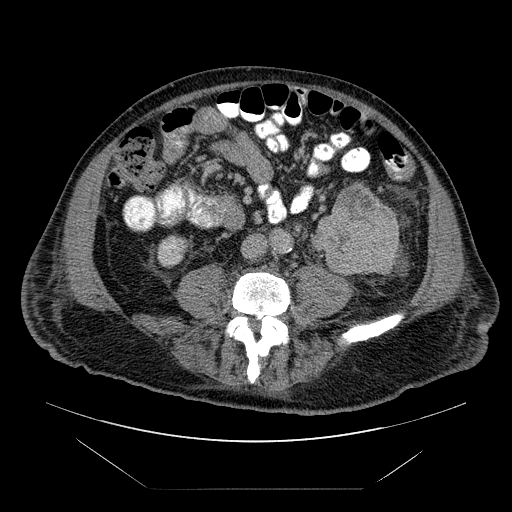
Picture 1: Contrast-enhanced CT, axial slice, soft-tissue window (W 360, L 60).
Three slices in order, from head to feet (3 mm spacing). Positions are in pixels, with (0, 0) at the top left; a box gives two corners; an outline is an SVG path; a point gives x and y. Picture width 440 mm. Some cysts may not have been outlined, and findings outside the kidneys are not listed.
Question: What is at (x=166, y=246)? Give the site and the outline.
Answer: Right kidney, 3.2 cm in long axis, mean 105 HU; outline M176 234L187 239L188 247L181 262L168 268L162 266L159 263L157 258V247L162 238L168 235Z.
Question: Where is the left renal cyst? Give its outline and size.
Answer: Outline M353 182L365 183L381 202L394 211L399 228V242L409 263L408 275L405 277L392 271L385 275L375 272L347 276L334 272L326 264L324 251L312 246L311 239L319 220L330 214L340 190Z, 9.4 × 7.4 cm.
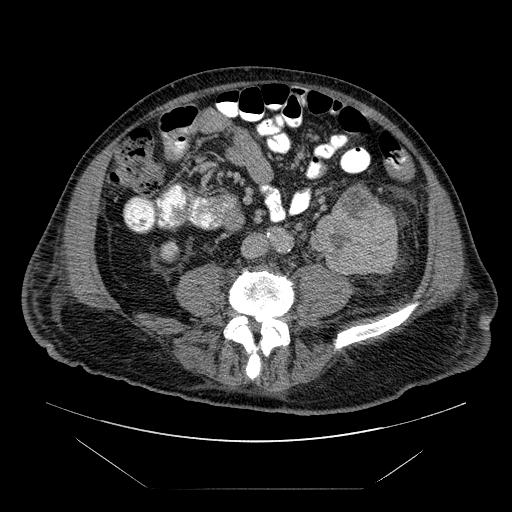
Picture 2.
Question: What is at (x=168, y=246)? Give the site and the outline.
Answer: Right kidney, 2.1 × 1.6 cm, about 90 HU; outline M170 239H173L179 248V251L177 258L173 261L169 262L162 260L160 252L162 244Z.
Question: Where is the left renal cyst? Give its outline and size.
Answer: Outline M356 183L364 185L393 212L397 228L398 253L407 263L403 266L404 270L394 267L386 274L347 275L330 269L326 265L323 253L312 248L310 240L319 219L331 212L340 194L348 187Z, 8.7 × 7.2 cm.
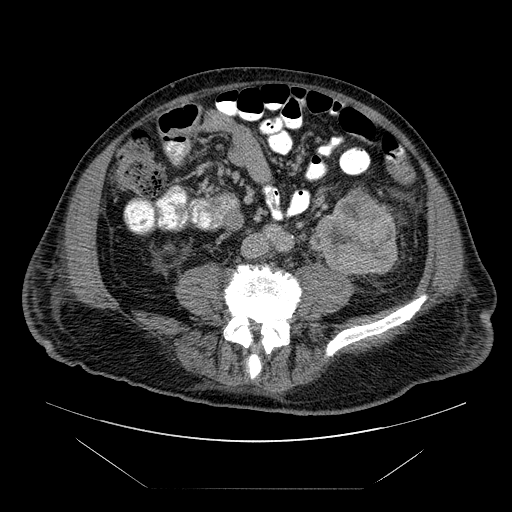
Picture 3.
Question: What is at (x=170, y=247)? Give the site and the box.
Answer: Right kidney, 0.7 × 0.6 cm; box x1=166 y1=244 x2=173 y2=250.
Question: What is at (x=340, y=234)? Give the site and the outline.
Answer: Left renal cyst, 7.9 × 7.5 cm; outline M359 187L387 206L394 218L398 258L391 270L383 274L348 275L333 270L326 264L321 252L312 249L310 240L319 220L331 213L335 204L350 189Z.